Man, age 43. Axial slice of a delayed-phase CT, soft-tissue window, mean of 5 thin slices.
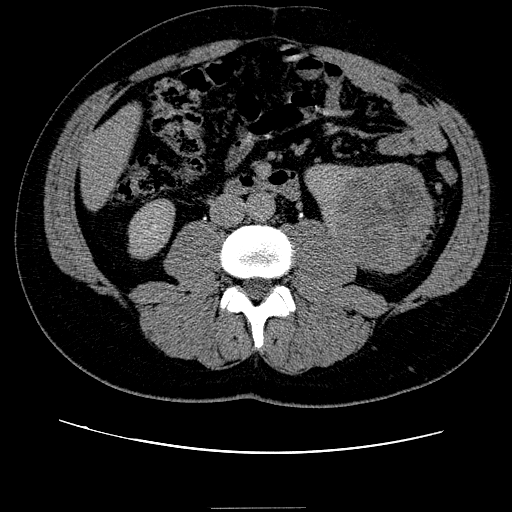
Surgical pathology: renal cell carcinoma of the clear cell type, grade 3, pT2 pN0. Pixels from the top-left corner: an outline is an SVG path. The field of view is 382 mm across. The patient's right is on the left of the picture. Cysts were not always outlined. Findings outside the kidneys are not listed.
- Right kidney: 5.1 × 3.1 cm; outline M161 198L168 199L175 210L168 240L157 253L147 258L133 257L128 250V229L133 215L148 202Z
- Left kidney: outline M330 163L355 167L347 174L332 200L327 226L317 201L306 185L305 172L316 164Z
- Tumor in the left kidney: 8.5 cm in long axis; outline M403 163L416 168L421 174L433 200L434 222L425 236L421 253L401 271L386 273L364 269L349 259L331 236L328 227L331 205L347 175L354 168Z